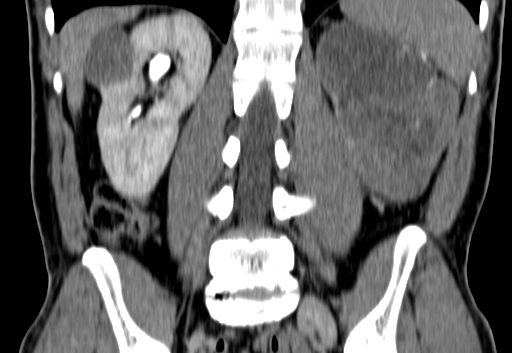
Contrast-enhanced CT (delayed phase), coronal reformat, soft-tissue window (W 300, L 70).
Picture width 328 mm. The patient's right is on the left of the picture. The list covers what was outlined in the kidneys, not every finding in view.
- Right kidney: 12.7 × 5.8 cm
- Mass in the left kidney: 12.5 × 8.0 cm
The mass in the left kidney proved to be papillary RCC.